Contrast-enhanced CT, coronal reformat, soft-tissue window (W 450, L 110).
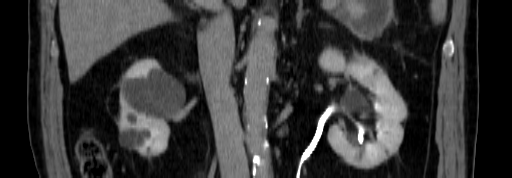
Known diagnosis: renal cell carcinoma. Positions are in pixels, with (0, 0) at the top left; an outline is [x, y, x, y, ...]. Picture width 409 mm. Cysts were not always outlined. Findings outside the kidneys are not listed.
- Cyst in the lower pole of the right kidney: 2.6 cm in long axis, about 15 HU; outline [129, 128, 133, 128, 137, 131, 147, 131, 149, 132, 149, 135, 146, 138, 143, 145, 137, 147, 134, 149, 130, 149, 121, 145, 119, 142, 120, 132, 126, 131]
- Right kidney (part 1 of 2): outline [149, 56, 157, 60, 161, 66, 159, 68, 149, 68, 146, 74, 139, 77, 122, 78, 118, 86, 126, 69, 137, 59, 145, 59]
- Right kidney (part 2 of 2): averaging 155 HU; outline [119, 91, 126, 103, 140, 114, 150, 119, 167, 119, 170, 129, 168, 143, 160, 155, 146, 158, 136, 151, 137, 147, 143, 145, 149, 132, 130, 127, 119, 132, 116, 123]
- Cyst in the middle part of the right kidney: 5.5 × 4.1 cm, averaging 20 HU; outline [149, 69, 162, 69, 182, 85, 185, 95, 183, 105, 178, 111, 166, 118, 150, 118, 132, 109, 122, 95, 119, 85, 122, 78, 139, 78]
- Left kidney: 10.4 cm in long axis; outline [326, 47, 335, 47, 347, 56, 356, 50, 376, 60, 407, 106, 407, 117, 402, 123, 404, 129, 403, 140, 397, 151, 386, 161, 373, 168, 357, 168, 342, 161, 331, 149, 327, 139, 330, 125, 338, 119, 343, 119, 347, 130, 355, 129, 350, 119, 342, 111, 343, 98, 348, 85, 357, 88, 365, 96, 369, 92, 356, 81, 347, 80, 342, 74, 332, 77, 319, 68, 318, 56]